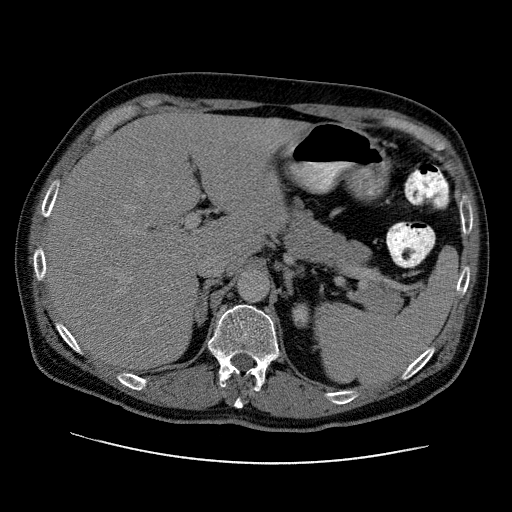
Axial slice of a delayed-phase CT, soft-tissue window (W 450, L 110).
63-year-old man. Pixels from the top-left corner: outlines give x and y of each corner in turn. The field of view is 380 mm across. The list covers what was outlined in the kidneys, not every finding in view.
- Left kidney: 19 × 13 mm, averaging 110 HU; <outline>297 303 305 303 309 309 309 320 305 326 297 326 292 318 292 309</outline>